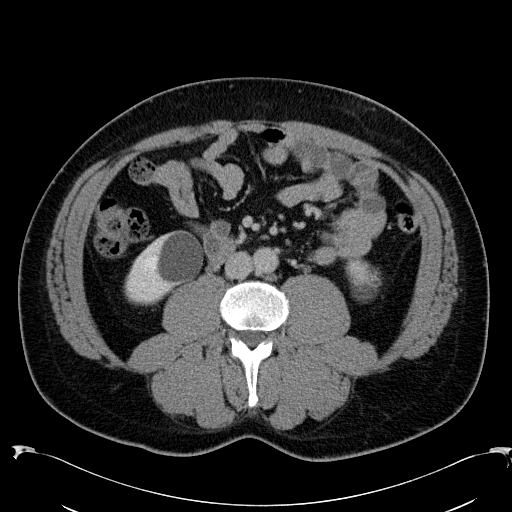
Picture 1: Axial slice of a contrast-enhanced CT, soft-tissue window (W 350, L 50).
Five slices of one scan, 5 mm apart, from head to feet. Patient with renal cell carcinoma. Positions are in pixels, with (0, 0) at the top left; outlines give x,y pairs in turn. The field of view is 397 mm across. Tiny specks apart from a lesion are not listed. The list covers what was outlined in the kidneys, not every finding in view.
- Right kidney: about 120 HU; outline (176,231,162,241,156,270,163,281,180,283,151,305,135,304,128,301,124,284,134,258,162,234)
- Cyst in the lower pole of the right kidney: 42 × 34 mm, about 5 HU; outline (184,231,195,237,202,249,200,268,191,280,181,282,163,280,157,270,158,256,163,241,174,232)
- Left kidney: 31 × 21 mm, mean 60 HU; outline (361,259,367,261,379,273,380,283,376,288,367,281,351,283,345,270,346,262)
- Cyst in the lower pole of the left kidney: 20 × 15 mm, averaging 0 HU; outline (367,282,375,287,375,293,373,297,365,301,359,300,352,293,351,286,352,283)
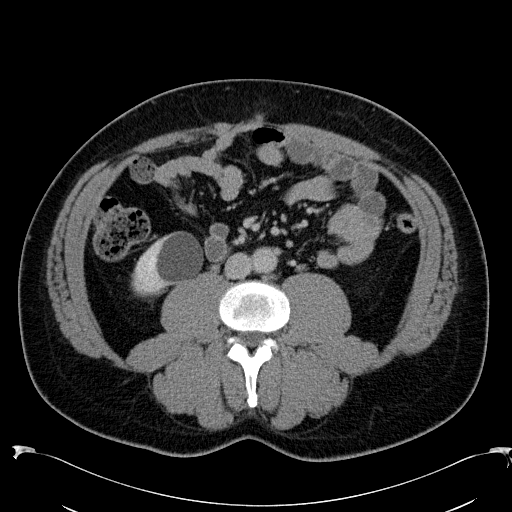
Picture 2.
- Right kidney: outline (169,234,156,254,155,267,162,280,175,283,156,296,135,295,131,287,131,276,136,261,157,239)
- Cyst in the lower pole of the right kidney: 42 × 35 mm, mean 0 HU; outline (174,232,186,232,192,234,201,248,202,261,200,268,192,279,176,282,163,280,159,277,156,267,157,254,163,241)
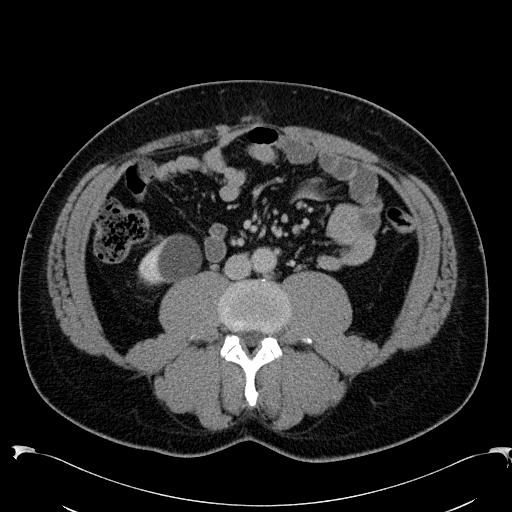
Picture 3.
- Right kidney: mean 105 HU; outline (166,238,157,254,156,267,161,277,166,281,157,284,146,284,139,279,137,273,138,265,146,252)
- Cyst in the lower pole of the right kidney: 40 × 34 mm, averaging 0 HU; outline (177,234,189,236,200,252,201,260,199,267,191,276,174,281,164,280,157,267,158,254,164,241,167,237)
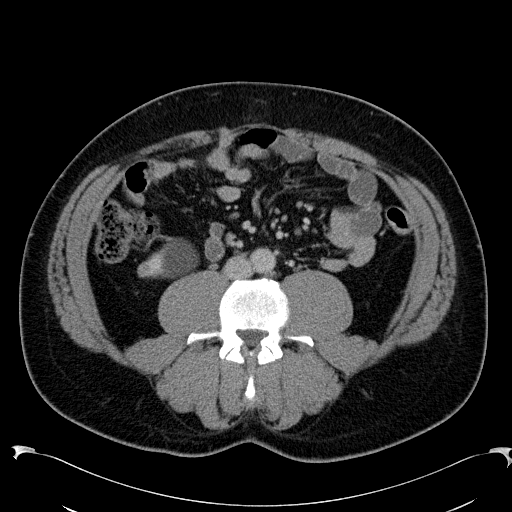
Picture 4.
- Right kidney: mean 80 HU; outline (160,251,161,276,141,276,147,274,150,270,149,265,144,262,153,253)
- Cyst in the lower pole of the right kidney: 34 mm in long axis, averaging 0 HU; outline (169,239,182,239,192,246,197,255,197,262,192,270,184,275,172,278,163,277,161,275,160,252)
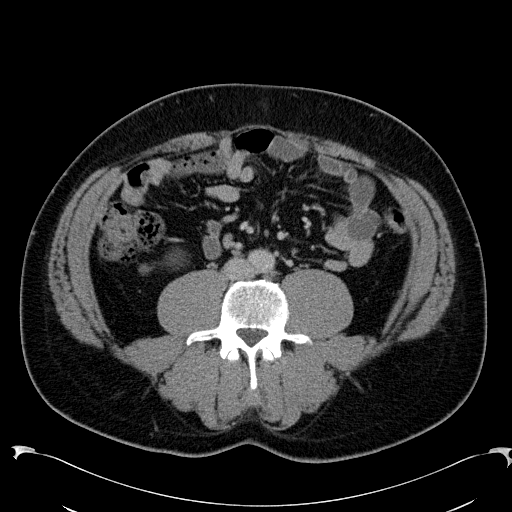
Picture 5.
- Outer part of the cyst in the lower pole of the right kidney: 18 mm in long axis; outline (174,249,178,249,185,253,186,260,183,265,176,268,167,265,164,262,165,255)